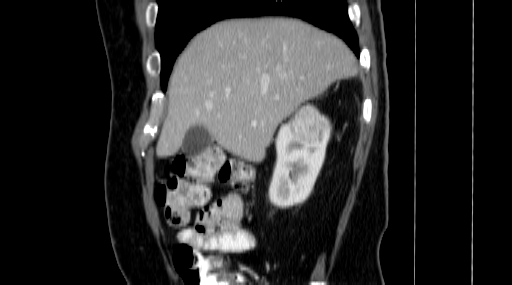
Sagittal reformat of a contrast-enhanced CT, soft-tissue window.
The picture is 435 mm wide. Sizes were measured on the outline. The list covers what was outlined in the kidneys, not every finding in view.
Right kidney. A mass in the right kidney is seen (39 × 33 mm).
The mass in the right kidney proved to be clear cell renal cell carcinoma.